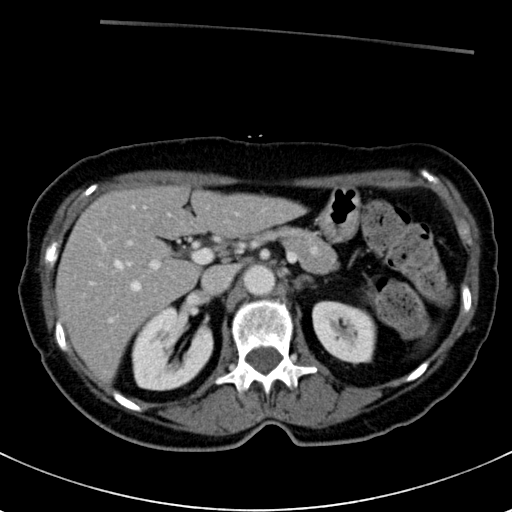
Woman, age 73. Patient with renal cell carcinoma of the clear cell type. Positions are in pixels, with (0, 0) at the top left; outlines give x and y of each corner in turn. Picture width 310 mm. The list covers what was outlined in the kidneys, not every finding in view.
| Finding | Details | Position |
|---|---|---|
| Right kidney | 56 mm in long axis | <outline>168 307 174 307 188 316 188 327 172 348 171 359 181 358 198 327 206 324 212 335 212 351 195 377 176 388 163 390 147 389 137 385 132 369 132 349 136 336 151 317</outline> |
| Left kidney | 48 × 34 mm | <outline>335 301 368 312 375 327 374 348 370 361 342 361 323 348 312 321 312 310 316 303</outline> |
Contrast-enhanced CT (venous phase), axial slice, soft-tissue window.